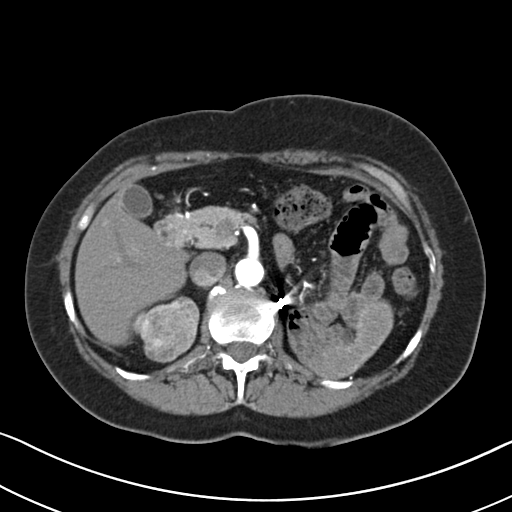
Picture 1: Arterial-phase CT, axial slice, soft-tissue window.
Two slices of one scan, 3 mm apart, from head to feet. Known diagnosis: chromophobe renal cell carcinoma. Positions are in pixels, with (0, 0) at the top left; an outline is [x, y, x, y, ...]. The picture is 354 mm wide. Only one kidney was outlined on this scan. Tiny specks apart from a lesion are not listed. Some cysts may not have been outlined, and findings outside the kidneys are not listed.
Right kidney: outline [158, 305, 146, 312, 137, 325, 139, 335, 134, 328, 134, 321, 139, 313].
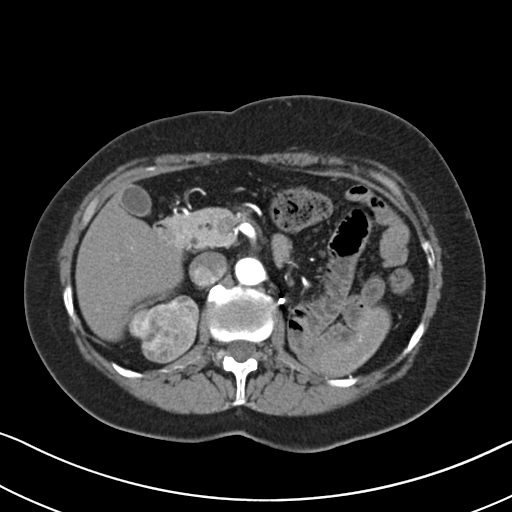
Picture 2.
Right kidney: outline [165, 303, 155, 307, 144, 315, 140, 320, 139, 327, 136, 329, 140, 338, 130, 334, 128, 325, 133, 311, 142, 307, 149, 308, 158, 304].